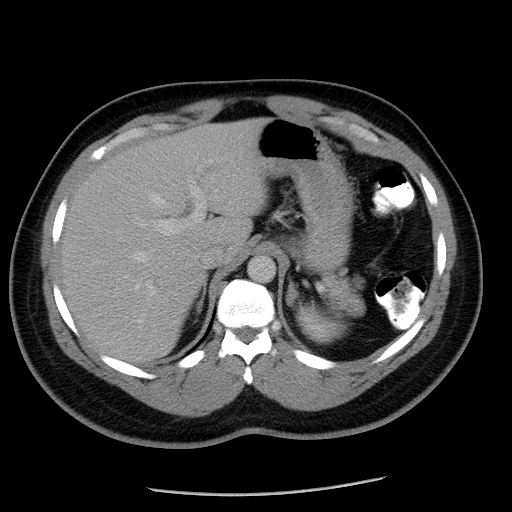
Picture 1: Axial slice of a venous-phase CT, soft-tissue window (W 360, L 60).
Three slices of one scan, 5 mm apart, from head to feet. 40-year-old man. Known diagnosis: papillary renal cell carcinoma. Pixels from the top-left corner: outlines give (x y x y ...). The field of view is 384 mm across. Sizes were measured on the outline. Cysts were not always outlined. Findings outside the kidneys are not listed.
[{"finding": "left kidney", "details": "4.0 × 2.3 cm, averaging 75 HU", "outline": "(305 304 314 305 323 313 345 325 345 331 341 336 330 342 321 343 314 341 303 334 296 320 296 313 298 308)"}]
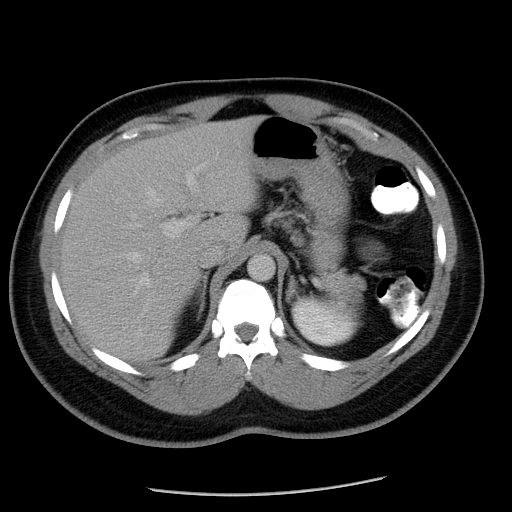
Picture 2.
[{"finding": "left kidney", "details": "5.4 × 3.3 cm, averaging 130 HU", "outline": "(310 296 347 310 358 317 360 324 346 342 325 346 301 335 293 322 291 306 299 297)"}]
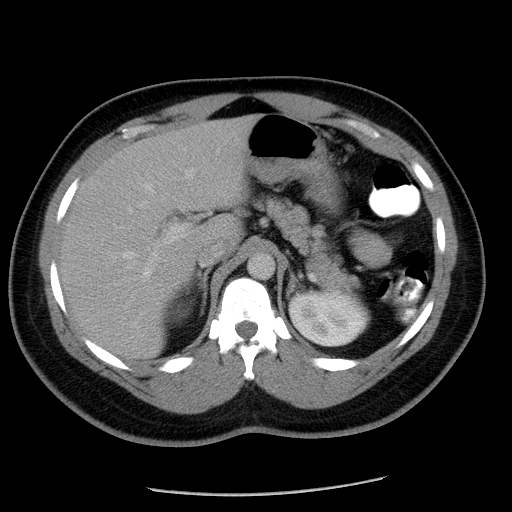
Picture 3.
[{"finding": "left kidney", "details": "6.2 × 4.2 cm, mean 135 HU", "outline": "(307 291 336 292 362 302 368 311 369 320 364 331 350 342 338 346 324 346 309 340 298 332 291 321 288 304 297 293)"}]